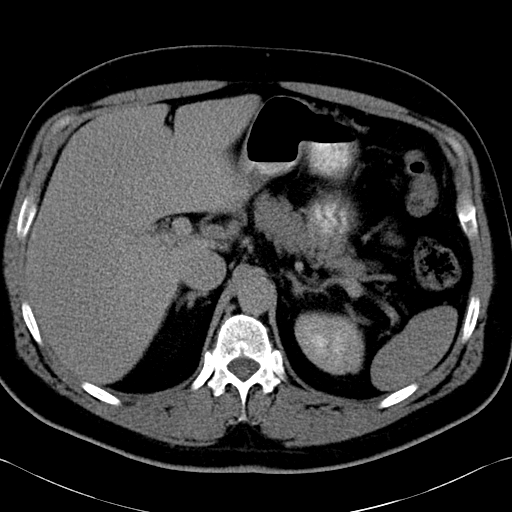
Picture 1: Contrast-enhanced CT (delayed phase), axial slice, soft-tissue window (W 300, L 70).
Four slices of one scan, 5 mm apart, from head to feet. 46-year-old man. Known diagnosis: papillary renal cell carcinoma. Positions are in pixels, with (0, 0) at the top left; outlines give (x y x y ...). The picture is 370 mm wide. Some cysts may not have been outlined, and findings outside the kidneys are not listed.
Left kidney: 6.0 × 4.4 cm, about 80 HU; outline (319 310 345 314 354 318 362 332 364 345 363 358 359 372 335 375 324 371 308 360 295 335 295 323 299 313).
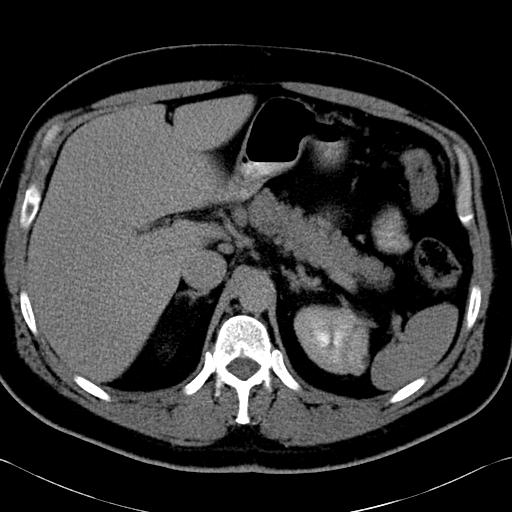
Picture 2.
Left kidney: 6.5 × 4.8 cm, mean 85 HU; outline (311 304 349 307 369 320 367 364 363 373 358 375 335 374 308 358 294 328 294 319 301 307).
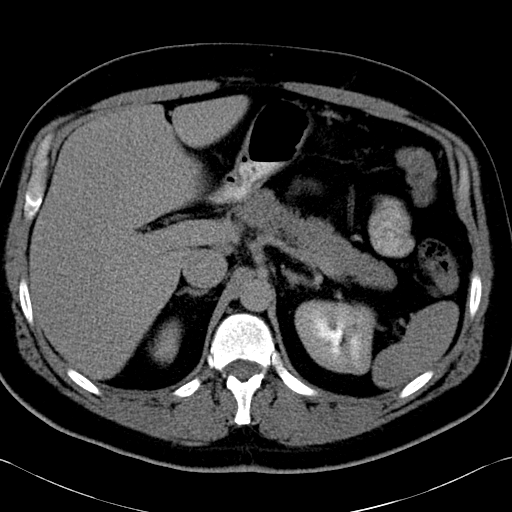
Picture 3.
The right kidney is seen (3.4 × 2.0 cm, mean 45 HU); outline (175 319 179 321 182 329 179 348 171 362 162 364 150 355 149 346 153 344 161 325). Left kidney: 6.9 cm in long axis; outline (312 299 361 303 374 310 376 326 372 338 371 362 366 373 357 375 334 372 313 361 295 327 295 312 300 303).
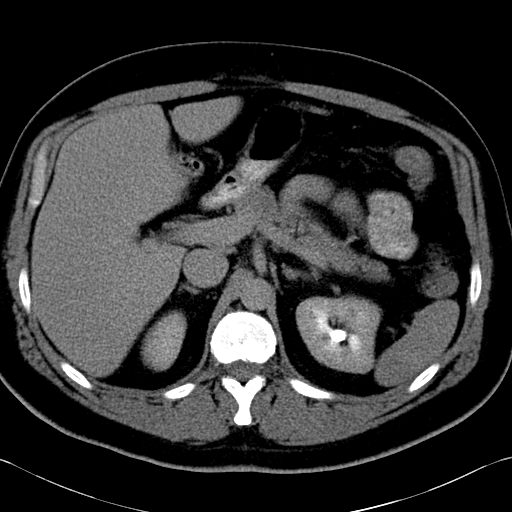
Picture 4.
Right kidney: 4.9 × 2.9 cm, about 75 HU; outline (173 309 181 310 187 324 181 349 166 369 154 371 146 367 141 359 140 348 144 334 164 313). The left kidney is seen (7.1 cm in long axis); outline (354 295 378 304 382 312 375 336 373 368 362 374 339 371 314 359 296 322 296 308 300 301 313 296 333 298).